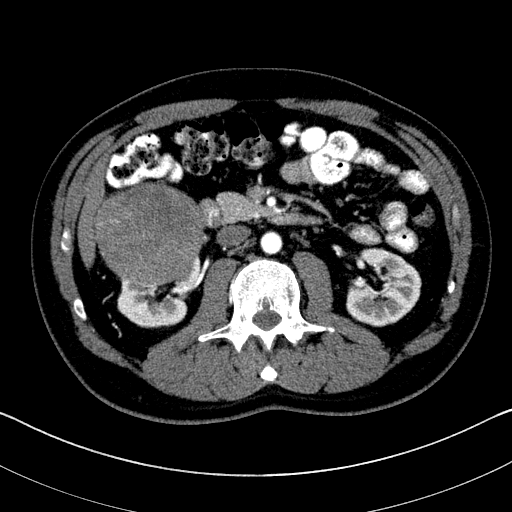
Contrast-enhanced CT (arterial phase), axial slice, soft-tissue window (W 300, L 70).
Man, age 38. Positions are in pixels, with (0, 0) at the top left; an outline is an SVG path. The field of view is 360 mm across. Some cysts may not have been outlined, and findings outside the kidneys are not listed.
[{"finding": "tumor in the right kidney", "details": "80 × 74 mm, about 60 HU", "outline": "M160 182L193 198L203 214L206 239L186 276L161 285H140L120 279L108 268L99 252L95 221L98 208L111 194L142 183Z"}, {"finding": "right kidney", "outline": "M198 258V281L186 299V314L178 322L143 326L134 323L118 310L117 299L122 279L139 286L164 285L165 290L155 296L160 301L173 287V282L190 272Z"}, {"finding": "left kidney", "details": "56 × 54 mm", "outline": "M369 248H381L401 257L417 271L420 279L418 298L414 306L397 320L382 325L358 320L351 315L347 306L349 287L358 280L378 296L388 283L384 268L372 265L362 257V251Z"}]
The tumor in the right kidney proved to be chromophobe renal cell carcinoma.